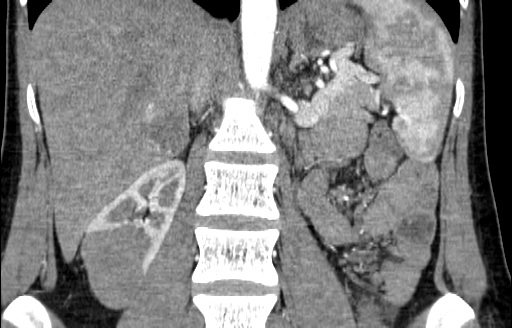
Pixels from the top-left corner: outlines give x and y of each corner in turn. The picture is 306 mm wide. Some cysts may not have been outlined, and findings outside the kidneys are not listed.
FINDINGS:
1. Tumor in the lower pole of the right kidney: 5.1 cm in long axis; <outline>129 226 139 236 143 280 140 284 137 294 127 306 110 308 99 302 90 289 87 274 81 266 81 242 85 234 89 232</outline>.
2. The picture shows the right kidney, <outline>169 159 180 159 185 165 185 187 171 225 147 272 143 265 140 236 133 228 105 227 85 233 90 221 100 209 145 171</outline>.
IMPRESSION: Tissue diagnosis of the tumor in the lower pole of the right kidney: papillary renal cell carcinoma.
Arterial-phase CT, coronal reformat, soft-tissue window (W 350, L 50).